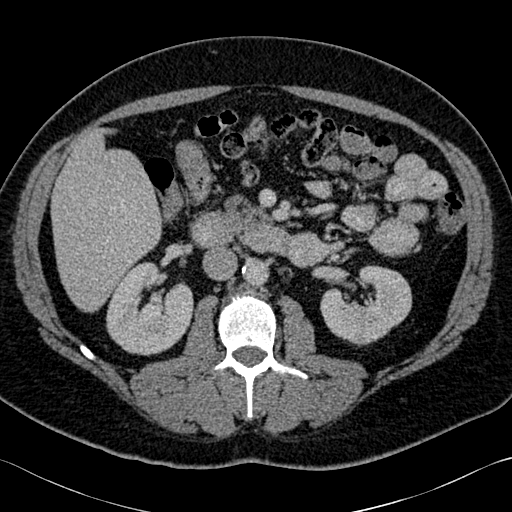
Contrast-enhanced CT, axial slice, soft-tissue window (W 350, L 50).
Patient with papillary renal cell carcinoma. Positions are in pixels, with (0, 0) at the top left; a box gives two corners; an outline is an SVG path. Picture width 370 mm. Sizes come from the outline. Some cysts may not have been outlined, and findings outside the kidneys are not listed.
Right kidney: 67 × 62 mm; outline M151 263L157 267L160 280L149 289L142 290L138 308L148 302L153 293L162 291L163 296L174 285L182 282L189 287L193 304L189 324L180 339L160 352L146 355L129 352L116 344L108 332L106 319L110 301L121 280L138 265Z. Outer part of the mass in the middle part of the left kidney: 8 mm in long axis; box x1=356 y1=334 x2=364 y2=344. Left kidney: 67 mm in long axis; outline M377 266L399 272L406 280L411 295L410 309L403 321L384 335L365 344L361 333L356 336L357 344L330 331L321 310V301L326 291L336 288L346 301L363 306L374 299L375 289L360 279L361 268Z.